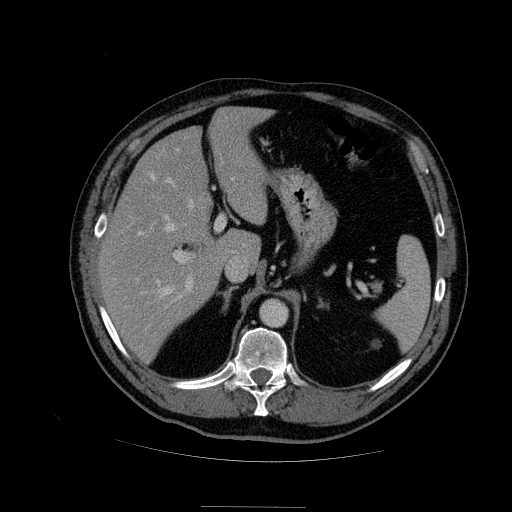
Picture 1: Contrast-enhanced CT, axial slice, soft-tissue window (W 450, L 110).
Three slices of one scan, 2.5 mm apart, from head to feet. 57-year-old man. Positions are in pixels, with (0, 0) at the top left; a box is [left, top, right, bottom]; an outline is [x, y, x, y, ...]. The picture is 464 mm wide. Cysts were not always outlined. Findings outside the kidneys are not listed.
- Edge of the left renal mass: 1.0 × 0.8 cm; box [371, 339, 381, 347]
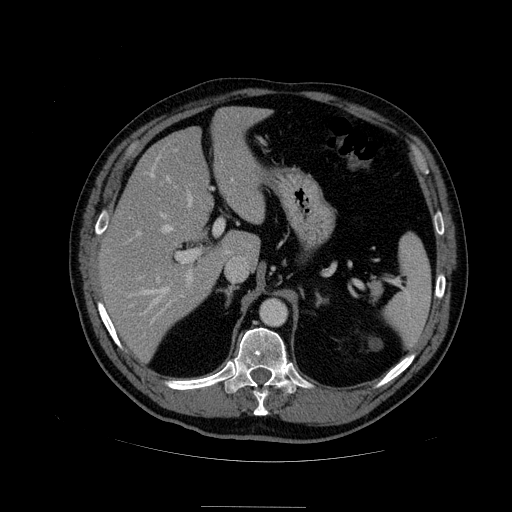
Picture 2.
- Edge of the left renal mass: 3.0 × 1.9 cm; outline [358, 327, 370, 327, 373, 331, 375, 337, 381, 341, 381, 347, 377, 350, 373, 350, 356, 344, 353, 340, 354, 328]
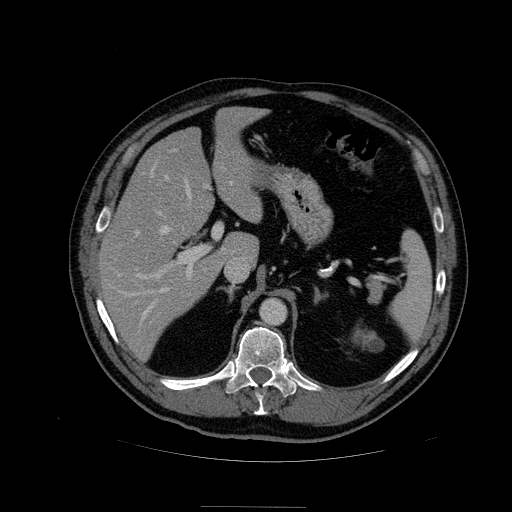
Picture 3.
- Left renal mass: 3.5 × 2.2 cm, mean 25 HU; outline [359, 324, 366, 325, 374, 329, 378, 337, 381, 339, 384, 344, 382, 350, 373, 352, 353, 345, 350, 339, 350, 328]
The left renal mass proved to be renal cell carcinoma of the clear cell type.